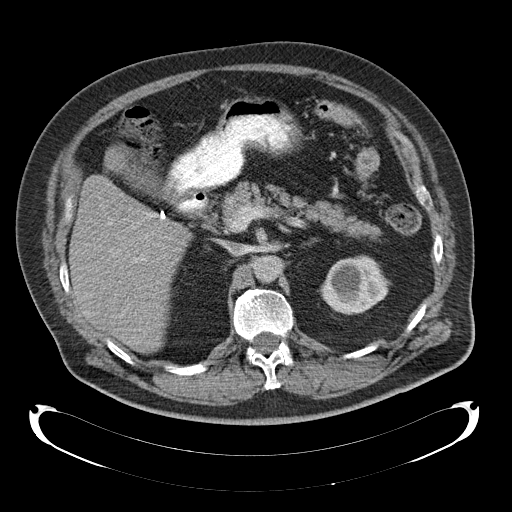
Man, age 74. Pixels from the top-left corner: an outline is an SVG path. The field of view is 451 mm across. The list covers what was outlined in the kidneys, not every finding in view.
The picture shows the left kidney, averaging 120 HU; outline M370 256L379 263L390 282L386 296L363 312L347 314L336 312L320 294V287L330 267L336 261L348 257Z.
Contrast-enhanced CT (venous phase), axial slice, soft-tissue window (W 400, L 40).